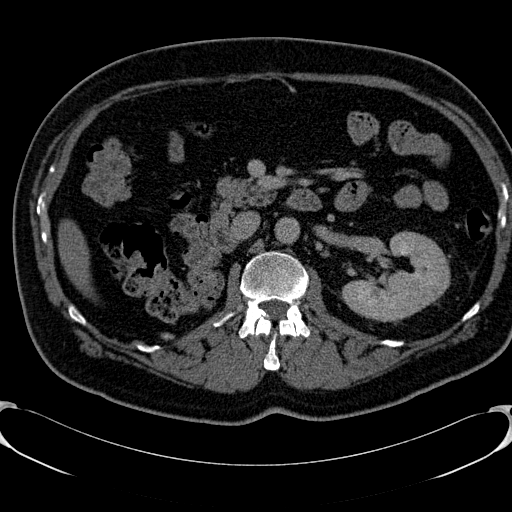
Picture 1: Axial slice of a venous-phase CT, soft-tissue window.
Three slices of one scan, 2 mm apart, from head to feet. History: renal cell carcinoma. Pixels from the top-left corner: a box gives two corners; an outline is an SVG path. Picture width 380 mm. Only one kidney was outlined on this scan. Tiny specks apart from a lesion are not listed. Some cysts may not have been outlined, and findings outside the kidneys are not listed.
Left kidney: 84 mm in long axis; outline M412 231L433 239L446 257L450 271V283L437 301L397 321H382L363 316L345 302L342 290L346 283L365 279L367 274L377 279L384 271L375 258L382 248L388 249L393 234Z.
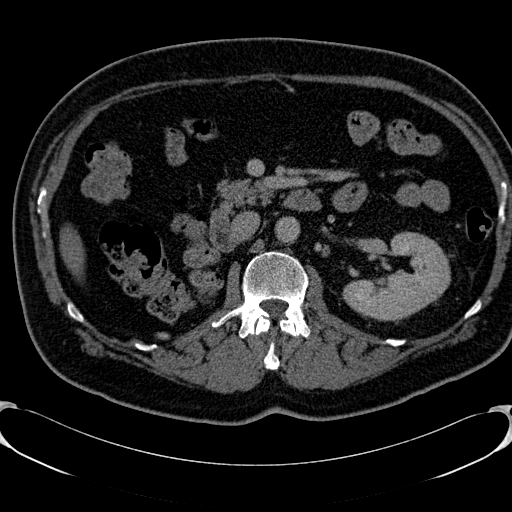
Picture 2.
The left kidney is seen; outline M410 231L434 239L448 259L451 278L447 288L435 301L401 319L381 320L361 314L344 299L343 292L345 286L354 280L379 278L400 269L410 274L413 272L408 257L385 255L387 262L391 267L389 270L382 267L377 257L383 247L389 248L394 234Z.
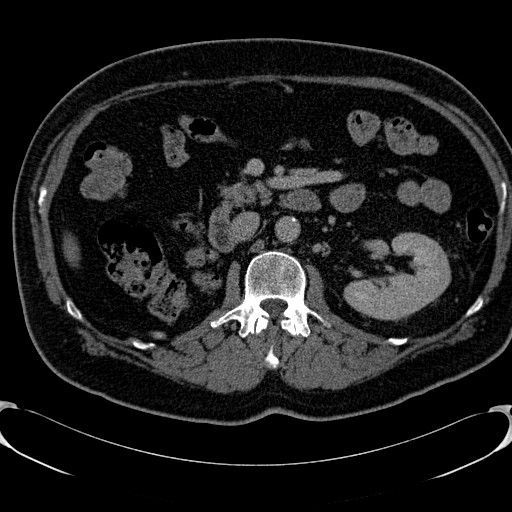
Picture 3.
Left kidney (part 1 of 2): 5 × 4 mm; box x1=356 y1=273 x2=362 y2=277. The picture shows the left kidney (part 2 of 2), outline M409 231L423 234L435 239L442 248L450 268L449 284L437 300L406 317L393 320L365 315L345 299L344 289L352 281L389 274L385 269V264L395 271L413 273L409 264L410 256L388 254L382 260L377 257L385 245L390 249L391 240L398 233Z.